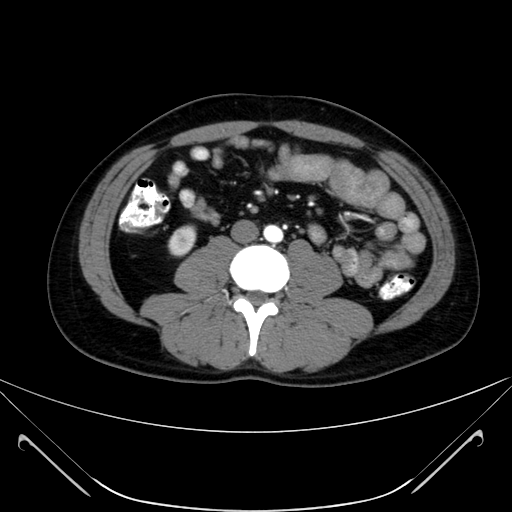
Picture 1: Axial slice of a contrast-enhanced CT (arterial phase), soft-tissue window, mean of 3 thin slices.
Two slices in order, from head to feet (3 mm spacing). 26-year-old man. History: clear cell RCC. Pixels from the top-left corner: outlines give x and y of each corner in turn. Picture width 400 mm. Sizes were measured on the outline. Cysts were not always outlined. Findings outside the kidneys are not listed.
FINDINGS: The picture shows the right kidney, 27 × 19 mm; <outline>187 225 193 226 195 229 196 236 191 250 179 256 171 254 168 249 168 243 174 231</outline>.
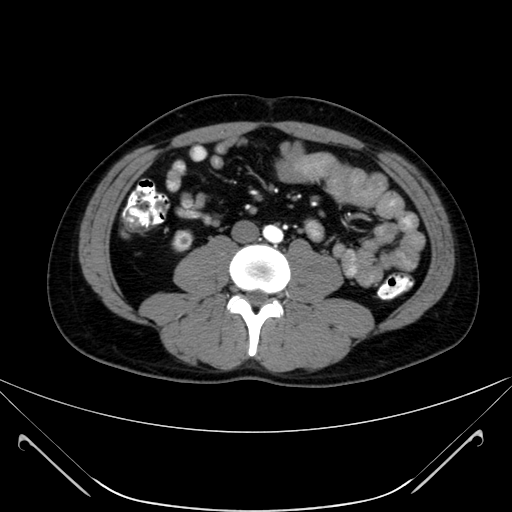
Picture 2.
FINDINGS: Right kidney: 19 × 14 mm; <outline>178 230 187 230 192 236 189 248 183 251 177 251 172 244 175 234</outline>.